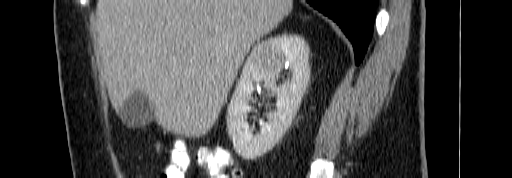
Contrast-enhanced CT (delayed phase), sagittal reformat, soft-tissue window (W 350, L 50).
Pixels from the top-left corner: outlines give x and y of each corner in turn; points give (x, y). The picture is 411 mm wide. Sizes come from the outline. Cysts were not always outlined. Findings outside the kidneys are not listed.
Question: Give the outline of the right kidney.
Answer: <outline>284 32 300 34 309 47 310 76 306 93 291 127 280 142 269 152 257 158 243 158 236 154 226 129 227 106 248 57 248 64 257 77 275 77 284 68 288 57 285 50 272 38</outline>.
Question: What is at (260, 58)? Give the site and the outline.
Answer: Right renal mass, 3.4 cm in long axis, mean 90 HU; <outline>271 38 276 41 286 53 287 57 285 65 275 77 258 77 249 64 249 54 257 41</outline>.
The right renal mass proved to be clear cell renal cell carcinoma.